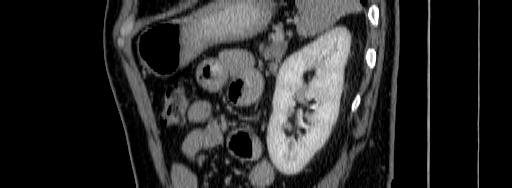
Sagittal reformat of a contrast-enhanced CT, soft-tissue window (W 400, L 90).
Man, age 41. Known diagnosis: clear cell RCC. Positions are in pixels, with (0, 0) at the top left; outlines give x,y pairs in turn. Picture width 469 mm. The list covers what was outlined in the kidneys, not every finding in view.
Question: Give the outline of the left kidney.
Answer: Outline (341,25,350,33,350,52,344,68,339,113,332,132,322,148,299,173,280,173,270,160,266,140,278,69,292,52,331,27), 147 × 64 mm.